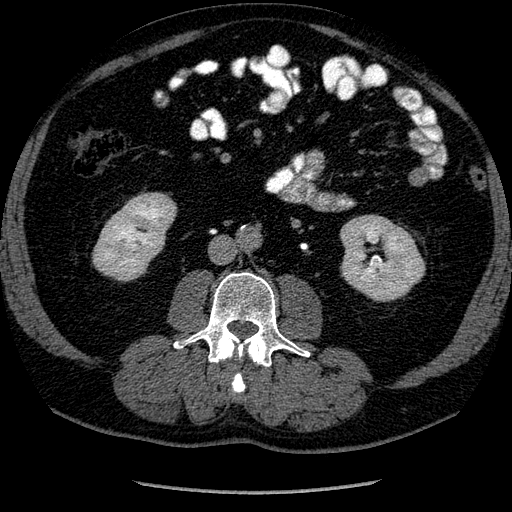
Picture 1: Axial slice of a delayed-phase CT, soft-tissue window (W 450, L 110).
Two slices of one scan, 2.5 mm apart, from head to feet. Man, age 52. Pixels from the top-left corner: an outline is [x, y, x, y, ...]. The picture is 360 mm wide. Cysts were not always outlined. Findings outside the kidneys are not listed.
The right kidney is seen (7.4 × 4.6 cm, about 165 HU); outline [160, 192, 169, 195, 176, 204, 177, 212, 165, 232, 162, 250, 150, 261, 147, 272, 134, 281, 119, 282, 96, 271, 92, 265, 91, 253, 104, 223, 129, 197, 139, 193]. Left kidney: 6.8 × 5.5 cm, about 160 HU; outline [366, 214, 383, 216, 409, 232, 425, 261, 425, 273, 403, 297, 389, 302, 373, 301, 349, 285, 340, 275, 344, 248, 340, 238, 340, 229, 356, 216].
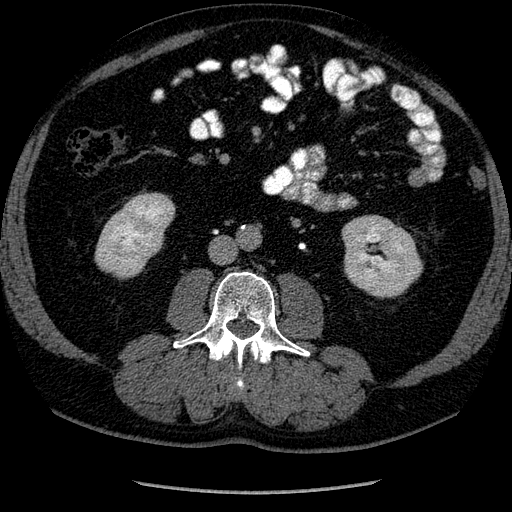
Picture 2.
Right kidney: 7.2 cm in long axis, averaging 170 HU; outline [157, 192, 169, 196, 175, 207, 174, 218, 164, 230, 160, 251, 148, 259, 144, 270, 137, 275, 121, 279, 99, 270, 94, 259, 100, 232, 111, 214, 129, 197, 139, 193]. The picture shows the left kidney, 6.5 cm in long axis, about 160 HU; outline [374, 214, 383, 216, 406, 231, 414, 241, 422, 262, 422, 270, 416, 281, 396, 297, 374, 297, 354, 286, 344, 274, 343, 260, 346, 248, 341, 231, 344, 225, 358, 216].